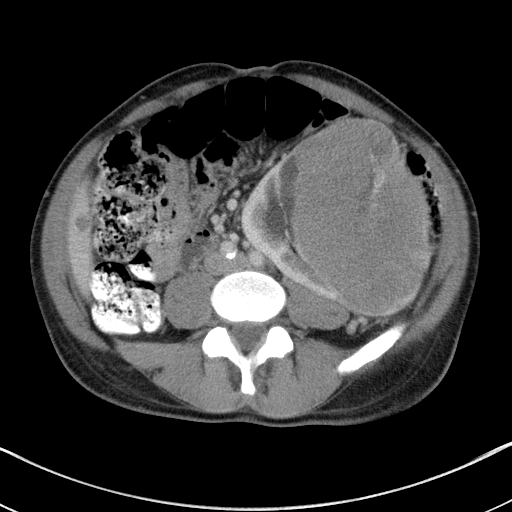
Picture 1: Contrast-enhanced CT (venous phase), axial slice, soft-tissue window (W 350, L 50).
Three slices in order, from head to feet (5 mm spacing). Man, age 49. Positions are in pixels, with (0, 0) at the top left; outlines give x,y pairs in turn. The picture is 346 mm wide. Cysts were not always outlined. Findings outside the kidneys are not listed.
The left kidney is seen; outline (283,160,279,173,280,199,289,216,295,249,309,267,315,280,325,287,330,296,318,293,284,275,268,257,255,249,243,232,242,211,245,202,266,171). Left renal mass: 138 × 94 mm, mean 55 HU; outline (345,118,360,122,361,134,371,145,379,139,385,145,394,146,408,173,421,182,425,194,430,228,427,232,432,252,430,263,414,300,404,309,393,314,372,316,354,313,331,297,325,287,315,280,309,267,298,253,290,216,281,200,280,173,284,161,302,140,337,119).
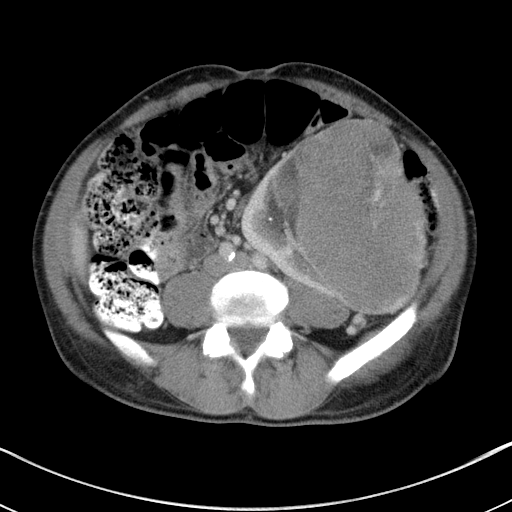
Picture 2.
The left kidney is seen; outline (282,160,274,178,275,198,292,221,296,243,305,261,329,293,283,274,268,257,253,249,242,233,242,216,253,191,266,171). The picture shows a left renal mass, 135 × 89 mm, about 60 HU; outline (341,120,351,120,357,123,361,140,374,154,381,158,389,154,396,155,401,165,403,177,407,182,416,185,424,207,427,259,420,272,416,291,394,312,367,314,355,311,330,294,316,278,298,246,293,221,275,195,274,186,277,172,283,159,296,144).
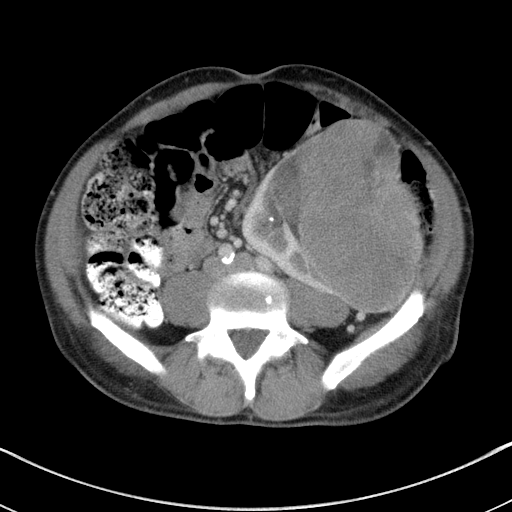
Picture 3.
The left kidney is seen; outline (275,165,271,180,274,201,285,218,294,226,307,264,330,292,318,290,286,275,268,257,252,249,244,238,242,222,247,206,264,175). The picture shows a left renal mass, 133 mm in long axis, averaging 55 HU; outline (348,120,356,122,356,138,362,147,380,158,395,162,399,179,410,188,420,204,418,215,421,219,423,253,416,280,402,302,390,311,368,313,356,310,330,292,307,264,294,226,285,218,274,201,272,180,276,164,301,141,336,122).
Pathology of the left renal mass: papillary RCC.